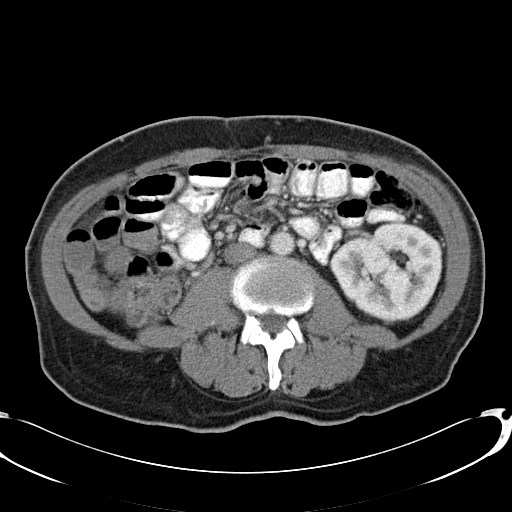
Picture 1: Contrast-enhanced CT (venous phase), axial slice, soft-tissue window.
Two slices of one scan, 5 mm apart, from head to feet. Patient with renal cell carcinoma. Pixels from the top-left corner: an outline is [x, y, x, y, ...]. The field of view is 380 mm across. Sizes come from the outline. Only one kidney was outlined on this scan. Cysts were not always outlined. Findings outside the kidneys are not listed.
FINDINGS: The picture shows the left kidney, 8.4 × 7.3 cm; outline [403, 223, 420, 228, 436, 239, 441, 251, 441, 272, 432, 295, 418, 313, 405, 319, 388, 321, 359, 309, 345, 295, 331, 270, 330, 263, 333, 254, 350, 240, 369, 238, 383, 224].
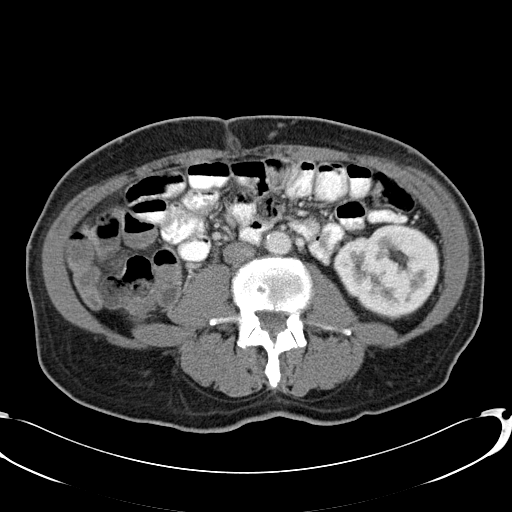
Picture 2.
FINDINGS: The picture shows the left kidney, 7.9 cm in long axis; outline [387, 225, 405, 226, 420, 231, 435, 244, 438, 254, 439, 268, 432, 291, 416, 309, 396, 317, 380, 314, 364, 307, 348, 292, 333, 265, 335, 256, 346, 244, 359, 237, 369, 236, 377, 228].